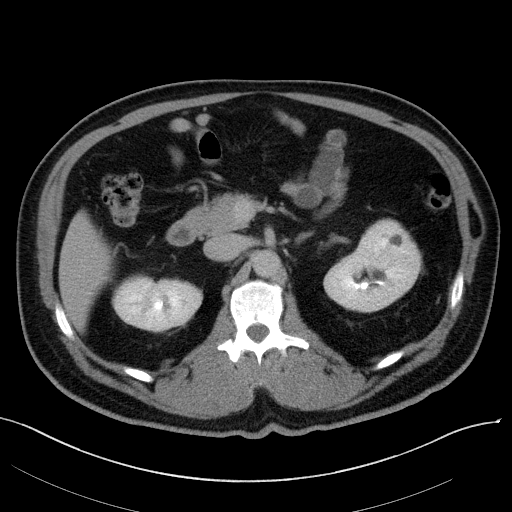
Picture 1: Axial slice of a contrast-enhanced CT (delayed phase), soft-tissue window (W 350, L 50).
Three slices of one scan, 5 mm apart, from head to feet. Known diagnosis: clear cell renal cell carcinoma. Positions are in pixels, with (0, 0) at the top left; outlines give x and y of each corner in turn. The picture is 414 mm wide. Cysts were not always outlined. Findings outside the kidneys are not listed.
The picture shows the right kidney, 7.5 × 4.7 cm, mean 120 HU; <outline>136 274 145 274 156 280 162 277 177 277 201 288 203 297 197 312 185 326 156 333 122 321 112 307 111 297 113 288 123 278</outline>. The left kidney is seen (8.5 × 5.9 cm, averaging 115 HU); <outline>382 218 396 220 409 232 421 253 421 269 413 287 390 305 370 313 348 310 329 299 323 281 329 267 354 249 370 224</outline>.
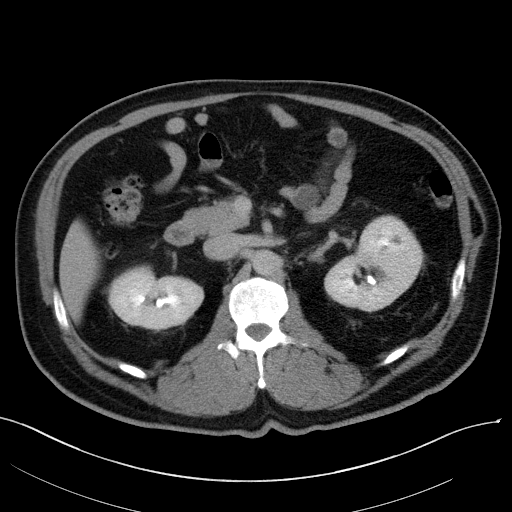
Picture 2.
Right kidney: 7.8 cm in long axis, mean 125 HU; <outline>146 264 158 277 168 275 189 278 203 288 204 296 198 309 184 325 153 331 128 325 114 313 108 300 111 281 128 268</outline>. The left kidney is seen (8.7 × 6.0 cm, mean 110 HU); <outline>387 214 402 219 414 233 424 255 411 287 389 305 372 312 347 307 329 299 324 287 324 278 334 263 353 251 348 247 352 240 357 242 365 224</outline>.
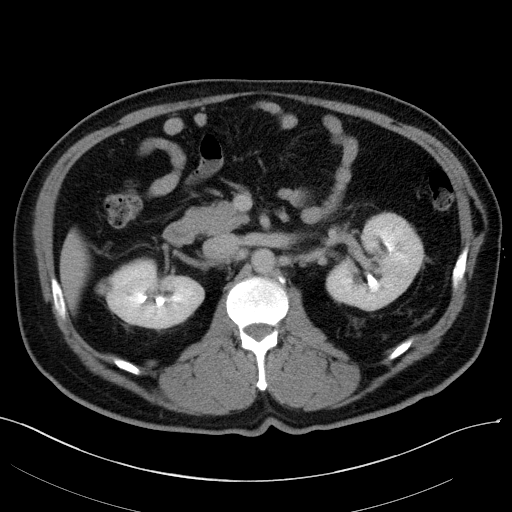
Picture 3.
Right kidney: 8.1 × 5.9 cm; <outline>146 257 155 260 160 273 167 268 168 273 172 270 175 275 189 276 198 281 204 289 204 299 183 323 160 330 130 325 109 310 105 296 114 286 108 277 122 264</outline>. Left kidney: 8.8 × 6.3 cm; <outline>380 212 394 212 413 225 423 246 423 262 403 294 377 310 365 311 337 302 327 291 326 279 336 263 337 257 347 254 346 244 352 235 361 232 366 219</outline>.